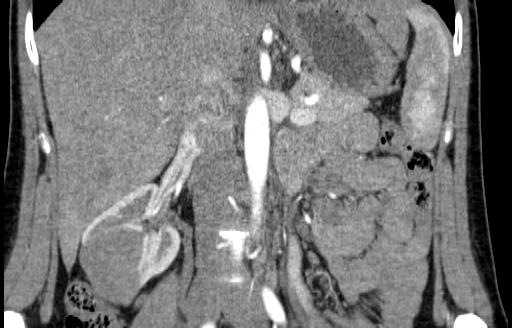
Coronal reformat of a contrast-enhanced CT (arterial phase), soft-tissue window.
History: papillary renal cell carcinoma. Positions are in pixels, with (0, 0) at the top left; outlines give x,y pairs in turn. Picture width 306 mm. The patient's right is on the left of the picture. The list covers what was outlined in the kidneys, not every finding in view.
The picture shows a tumor in the lower pole of the right kidney, 51 mm in long axis; outline (100,224,131,228,142,234,144,257,141,286,128,304,109,302,95,294,80,264,79,254,85,234). Right kidney: outline (144,184,165,184,168,187,172,188,176,195,176,201,171,208,177,213,180,221,178,232,181,239,180,246,171,264,159,275,150,278,142,287,145,248,141,232,132,227,122,227,113,223,101,223,85,234,83,237,83,234,86,228,100,213,135,188).